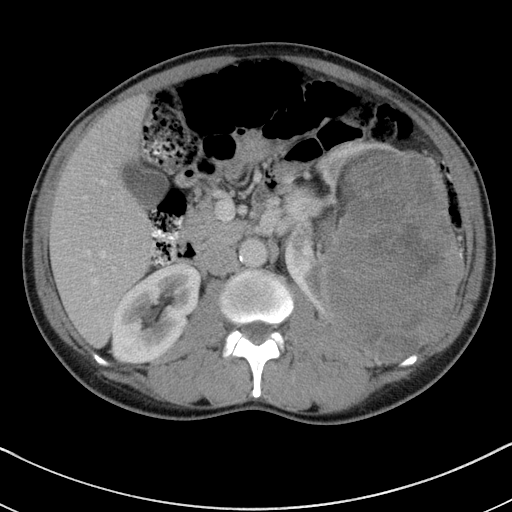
Picture 1: Contrast-enhanced CT (venous phase), axial slice, soft-tissue window (W 350, L 50).
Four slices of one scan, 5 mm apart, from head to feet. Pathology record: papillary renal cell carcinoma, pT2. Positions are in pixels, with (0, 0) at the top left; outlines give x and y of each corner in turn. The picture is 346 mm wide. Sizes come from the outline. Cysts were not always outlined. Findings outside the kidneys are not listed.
- Right kidney: 8.2 × 4.8 cm; <outline>181 263 193 266 200 276 198 300 178 339 169 350 149 362 126 363 115 360 111 350 114 312 122 296 145 277 163 267</outline>
- Left kidney: 8.6 × 3.5 cm; <outline>296 185 310 186 321 196 334 194 334 211 326 221 323 253 317 272 320 299 318 309 293 281 284 260 283 242 288 220 283 197</outline>
- Tumor in the left kidney: 14.7 × 9.8 cm, mean 45 HU; <outline>392 148 400 151 414 151 425 156 440 173 446 193 447 213 454 230 462 244 464 274 457 286 453 311 446 323 444 333 440 339 424 345 395 364 386 365 375 362 342 339 318 313 321 299 318 289 318 272 324 253 326 221 340 207 339 205 335 204 335 196 339 196 341 181 336 180 333 171 335 166 374 150</outline>
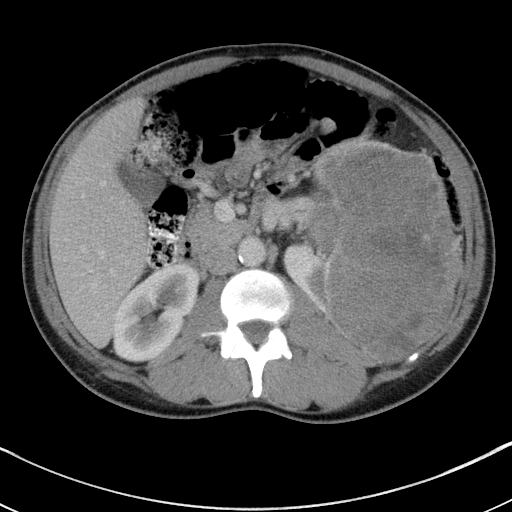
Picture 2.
- Right kidney: 7.8 × 4.4 cm; <outline>174 264 191 266 199 278 195 301 171 344 160 354 144 361 125 360 115 354 113 346 115 314 124 296 162 267</outline>
- Left kidney: <outline>297 196 309 196 313 202 305 220 307 234 326 257 322 277 322 307 317 307 293 283 284 268 283 253 291 242 290 232 297 215 294 199</outline>
- Tumor in the left kidney: 14.8 × 10.2 cm, mean 45 HU; <outline>391 145 402 151 421 153 432 161 443 184 452 229 461 243 462 270 455 286 450 316 441 335 434 341 418 346 403 360 387 364 376 362 360 347 346 340 318 309 323 307 323 277 327 257 308 234 306 221 314 206 311 197 317 188 317 175 328 156 339 155 349 150 376 149</outline>
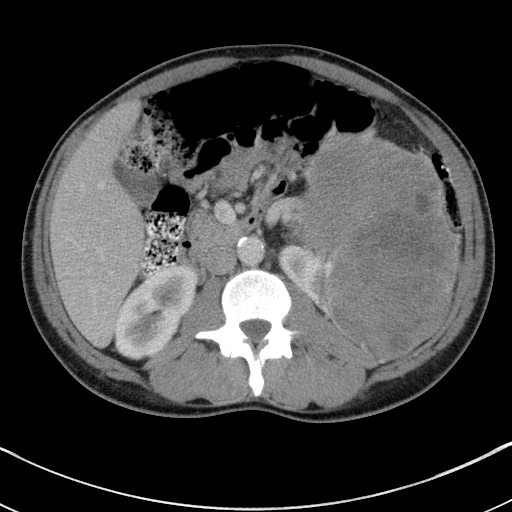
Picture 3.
- Right kidney: 7.6 × 4.1 cm; <outline>164 267 191 267 196 276 193 299 169 342 159 351 140 359 121 354 115 346 115 325 122 305 134 288</outline>
- Left kidney: averaging 105 HU; <outline>288 236 295 237 326 262 322 309 287 279 281 269 277 256</outline>
- Tumor in the left kidney: 15.7 × 10.7 cm, averaging 50 HU; <outline>344 134 359 134 366 141 379 138 426 156 442 182 445 210 453 229 460 237 460 261 452 300 440 331 403 356 383 362 348 339 325 314 323 292 326 262 290 231 298 197 306 190 313 156 326 144</outline>
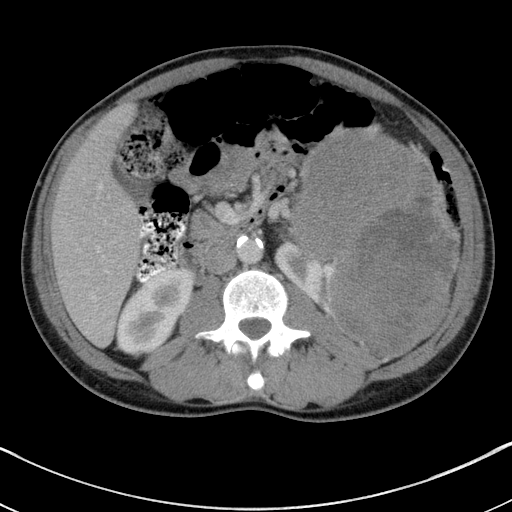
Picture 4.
- Right kidney: 7.2 × 3.8 cm, averaging 115 HU; <outline>178 267 191 271 193 288 189 302 168 340 147 353 135 355 121 351 116 344 116 331 123 307 130 295 161 270</outline>
- Left kidney: about 105 HU; <outline>286 236 299 246 303 253 329 266 324 310 287 280 275 263 275 251</outline>
- Tumor in the left kidney: 15.8 × 11.0 cm, about 50 HU; <outline>362 129 371 135 384 133 426 155 436 180 442 185 446 211 460 235 450 301 443 320 431 336 392 359 377 357 338 329 332 318 325 312 330 266 303 253 286 232 290 215 288 205 301 187 303 164 317 144 341 131</outline>